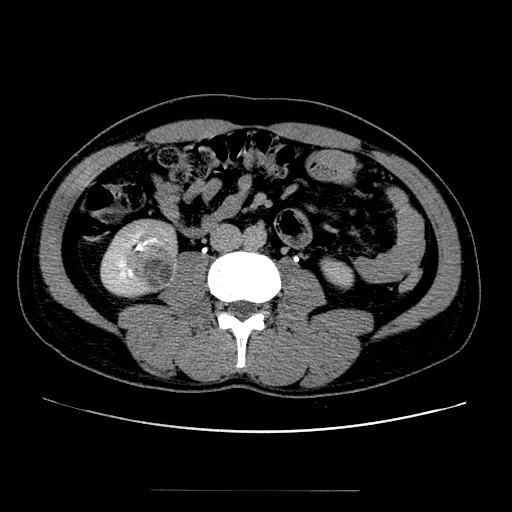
Picture 1: Contrast-enhanced CT (delayed phase), axial slice, soft-tissue window (W 300, L 70).
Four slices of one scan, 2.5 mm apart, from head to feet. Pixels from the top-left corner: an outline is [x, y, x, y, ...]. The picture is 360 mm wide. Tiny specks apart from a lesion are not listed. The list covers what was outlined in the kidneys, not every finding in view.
The right kidney is seen (about 130 HU); outline [141, 219, 156, 219, 172, 225, 177, 241, 176, 261, 165, 248, 155, 243, 134, 252, 129, 259, 135, 279, 147, 289, 157, 291, 129, 299, 117, 297, 103, 287, 99, 272, 101, 259, 119, 228]. The picture shows a mass in the lower pole of the right kidney, 3.5 × 3.1 cm, averaging 60 HU; outline [152, 244, 165, 248, 175, 258, 176, 262, 173, 282, 157, 290, 151, 290, 138, 282, 130, 267, 131, 255]. The left kidney is seen (3.0 × 1.8 cm, about 90 HU); outline [325, 256, 328, 256, 345, 262, 353, 272, 354, 281, 353, 286, 350, 288, 343, 290, 326, 281, 320, 269, 319, 262, 320, 259].
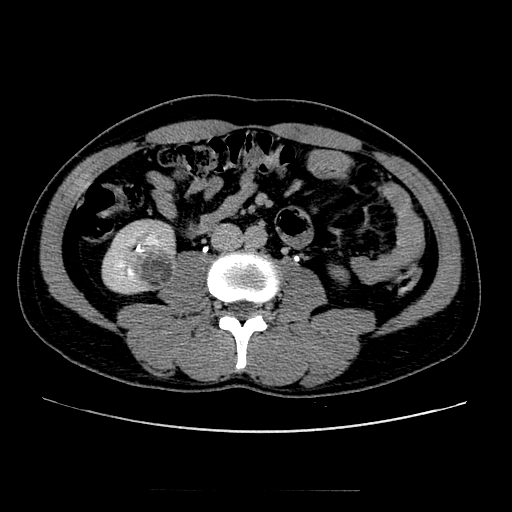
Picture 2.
Right kidney: averaging 130 HU; outline [142, 219, 159, 220, 170, 224, 175, 238, 174, 260, 169, 253, 150, 247, 133, 256, 131, 260, 136, 277, 154, 290, 125, 294, 111, 290, 103, 284, 102, 260, 117, 230]. A mass in the lower pole of the right kidney is seen (3.2 cm in long axis, averaging 45 HU); outline [150, 248, 155, 248, 169, 254, 174, 261, 174, 271, 171, 282, 156, 289, 151, 289, 143, 285, 136, 277, 132, 267, 133, 256]. The picture shows the left kidney, 1.8 × 1.0 cm, mean 40 HU; outline [330, 264, 340, 266, 348, 271, 349, 276, 347, 284, 341, 283, 331, 276, 328, 270, 328, 266].
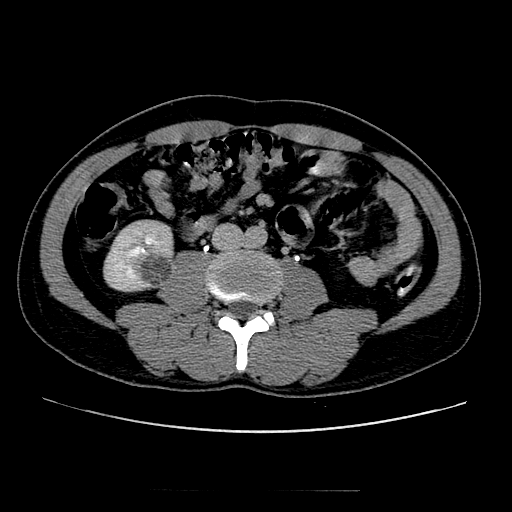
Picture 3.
Right kidney: averaging 125 HU; outline [146, 219, 160, 221, 170, 226, 173, 237, 172, 259, 152, 250, 141, 254, 132, 263, 141, 282, 151, 288, 126, 292, 110, 287, 104, 281, 103, 261, 118, 230, 134, 221]. A mass in the lower pole of the right kidney is seen (3.0 cm in long axis, averaging 35 HU); outline [152, 251, 159, 252, 171, 258, 173, 269, 169, 282, 154, 288, 142, 283, 133, 267, 135, 258, 142, 254].
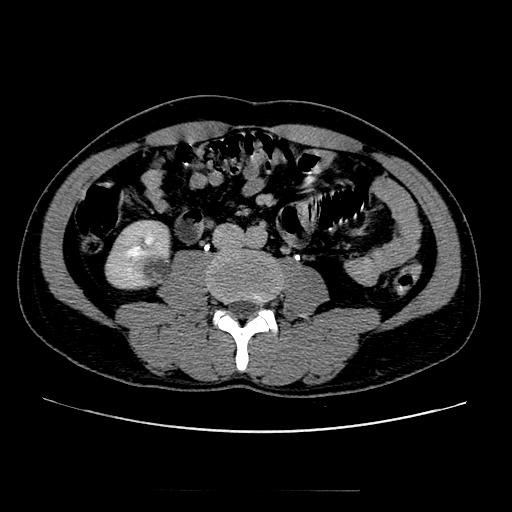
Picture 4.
The right kidney is seen (5.8 × 4.0 cm, averaging 120 HU); outline [140, 220, 164, 223, 170, 231, 170, 260, 150, 253, 142, 256, 137, 263, 141, 278, 150, 286, 129, 290, 111, 286, 104, 274, 104, 265, 120, 231]. A mass in the lower pole of the right kidney is seen (2.5 × 2.3 cm, about 40 HU); outline [150, 254, 155, 254, 169, 259, 170, 262, 170, 273, 169, 277, 163, 283, 154, 286, 148, 285, 144, 282, 138, 267, 139, 259, 143, 256].
Tissue diagnosis of the mass in the lower pole of the right kidney: clear cell RCC.